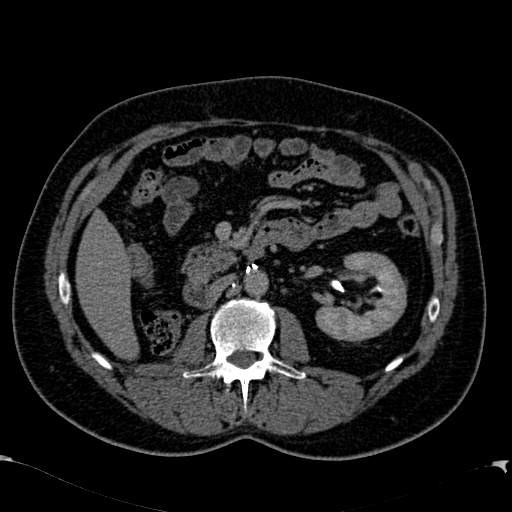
Picture 1: Axial slice of a delayed-phase CT, soft-tissue window (W 450, L 110), mean of 3 thin slices.
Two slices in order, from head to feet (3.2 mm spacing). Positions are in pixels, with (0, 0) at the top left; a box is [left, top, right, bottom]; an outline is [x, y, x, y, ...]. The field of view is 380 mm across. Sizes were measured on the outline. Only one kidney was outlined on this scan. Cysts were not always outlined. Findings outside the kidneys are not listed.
The left kidney is seen (73 mm in long axis, mean 115 HU); outline [357, 252, 373, 252, 388, 257, 405, 282, 404, 310, 393, 326, 375, 337, 358, 342, 334, 339, 316, 323, 316, 311, 321, 305, 320, 297, 325, 292, 334, 298, 335, 306, 341, 305, 343, 300, 354, 304, 359, 297, 363, 299, 365, 297, 380, 297, 378, 291, 369, 293, 377, 284, 372, 276, 362, 283, 352, 280, 342, 281, 345, 290, 343, 293, 330, 285, 331, 279, 344, 272, 345, 256].
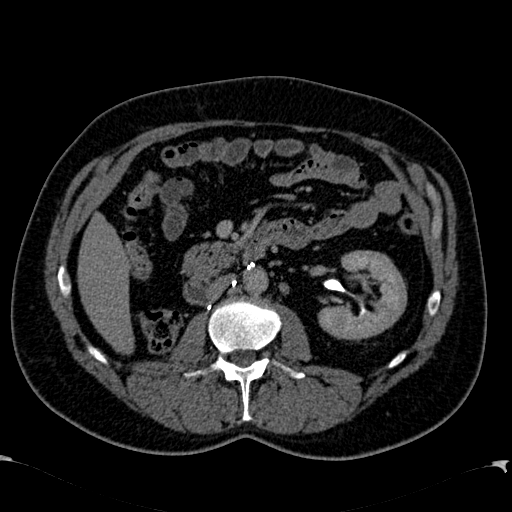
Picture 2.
The picture shows the left kidney (part 1 of 2), 4 × 2 mm; box [351, 283, 356, 286]. The picture shows the left kidney (part 2 of 2), 73 mm in long axis, about 125 HU; outline [368, 250, 387, 255, 400, 272, 406, 286, 404, 310, 390, 327, 358, 341, 336, 338, 320, 327, 317, 315, 323, 307, 335, 303, 329, 301, 323, 303, 321, 299, 331, 295, 351, 304, 355, 315, 360, 307, 348, 294, 327, 289, 328, 280, 333, 277, 348, 290, 363, 294, 360, 283, 346, 279, 348, 273, 341, 260, 350, 252].